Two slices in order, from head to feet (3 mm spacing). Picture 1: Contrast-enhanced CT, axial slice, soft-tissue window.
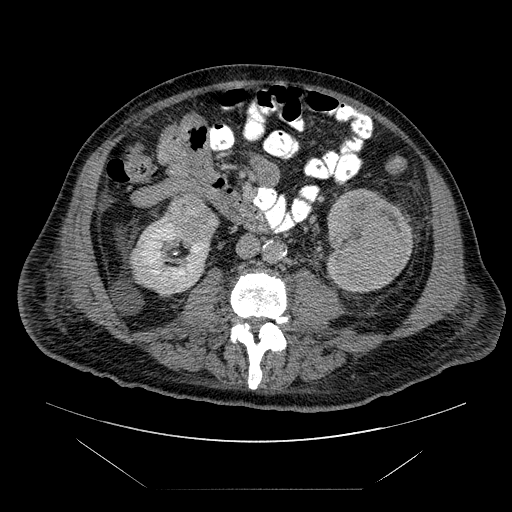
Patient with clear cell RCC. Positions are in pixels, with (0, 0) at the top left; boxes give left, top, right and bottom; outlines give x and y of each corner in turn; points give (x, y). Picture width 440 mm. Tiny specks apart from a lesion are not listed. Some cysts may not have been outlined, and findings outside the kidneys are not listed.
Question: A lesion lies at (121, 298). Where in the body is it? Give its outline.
Answer: Cyst in the right kidney, 33 × 25 mm; <outline>125 279 131 281 140 293 144 301 140 311 135 314 120 315 115 308 109 292 109 289 114 282</outline>.
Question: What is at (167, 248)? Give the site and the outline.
Answer: Right kidney, 73 × 66 mm; <outline>164 215 182 238 192 244 209 244 204 270 195 284 185 291 166 297 135 283 129 263 130 253 141 231</outline>.
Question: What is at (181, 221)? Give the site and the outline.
Answer: Right renal mass, 50 × 35 mm; <outline>194 194 201 197 216 214 219 222 209 242 192 243 177 233 165 214 172 197</outline>.
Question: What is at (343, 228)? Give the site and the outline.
Answer: Left kidney; <outline>354 189 366 189 378 196 373 201 360 201 354 205 350 213 349 229 335 258 340 272 356 290 347 291 334 284 327 272 326 264 332 250 328 240 327 216 333 203 341 195</outline>.
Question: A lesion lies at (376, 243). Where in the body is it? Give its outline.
Answer: Left renal cyst, 85 mm in long axis; <outline>380 196 396 206 411 229 412 247 407 264 392 282 377 290 360 292 349 284 339 269 336 258 350 229 351 213 354 206 361 202 373 201</outline>.
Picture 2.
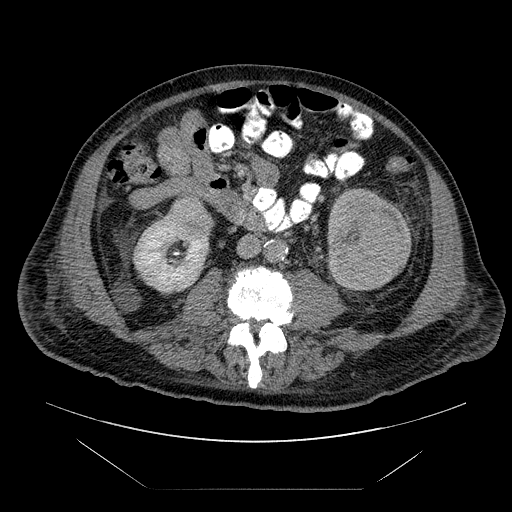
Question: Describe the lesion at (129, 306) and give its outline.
Answer: Cyst in the right kidney, 28 × 24 mm; <outline>123 282 127 282 133 285 138 291 141 299 139 307 133 311 125 313 120 312 114 303 111 292 117 284</outline>.
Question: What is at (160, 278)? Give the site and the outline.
Answer: Right kidney, 71 × 64 mm; <outline>166 215 182 237 190 239 209 237 209 251 202 271 194 284 182 291 163 294 144 284 137 277 132 257 134 246 143 230</outline>.
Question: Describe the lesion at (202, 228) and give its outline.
Answer: Outer part of the right renal mass, 44 mm in long axis; <outline>191 196 203 202 215 223 209 236 190 238 182 236 174 223 168 218 168 211 175 198</outline>.
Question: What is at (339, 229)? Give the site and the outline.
Answer: Left kidney (part 1 of 3); <outline>346 191 343 206 348 228 337 257 340 270 355 290 337 284 328 267 328 219 333 203</outline>.
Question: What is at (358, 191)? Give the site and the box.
Answer: Left kidney (part 2 of 3), 7 mm in long axis; <box>356 189 363 194</box>.
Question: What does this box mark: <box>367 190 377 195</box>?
Answer: Left kidney (part 3 of 3), 10 mm in long axis.
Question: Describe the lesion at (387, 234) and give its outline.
Answer: Left renal cyst, 89 × 65 mm; <outline>350 189 356 189 355 193 359 195 366 189 369 196 379 196 394 204 408 226 411 244 405 266 380 288 354 289 340 270 338 256 349 228 344 205 346 192</outline>.